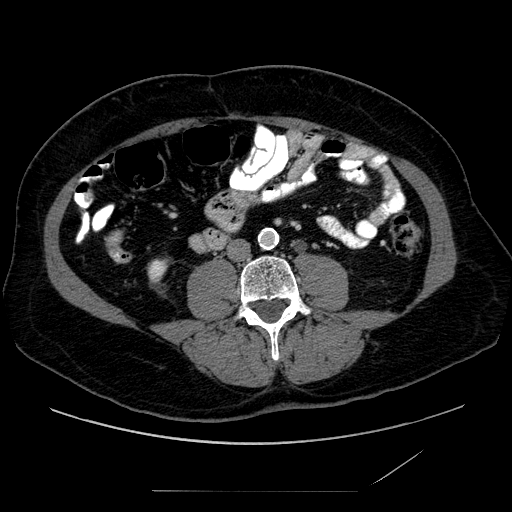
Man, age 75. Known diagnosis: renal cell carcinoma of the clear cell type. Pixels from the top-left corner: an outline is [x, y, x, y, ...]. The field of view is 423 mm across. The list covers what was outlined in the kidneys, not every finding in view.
The right kidney is seen (23 mm in long axis); outline [154, 259, 166, 259, 168, 264, 162, 278, 157, 282, 150, 282, 147, 274, 148, 263].
Axial slice of a contrast-enhanced CT, soft-tissue window.